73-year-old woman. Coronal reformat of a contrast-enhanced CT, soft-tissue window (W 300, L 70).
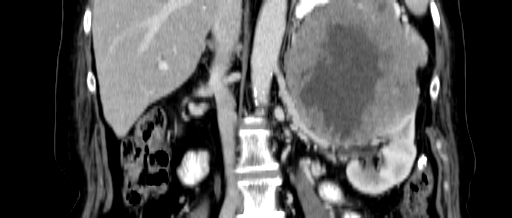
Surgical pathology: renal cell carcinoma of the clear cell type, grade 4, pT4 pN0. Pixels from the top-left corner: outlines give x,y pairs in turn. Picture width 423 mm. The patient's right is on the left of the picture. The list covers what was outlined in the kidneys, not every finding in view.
The region outlined for the mass in the left kidney is seen; outline (322,6,381,6,387,9,397,22,401,34,400,41,396,43,388,51,388,81,390,83,399,87,417,91,418,101,414,111,400,118,388,132,367,144,353,144,348,150,340,153,331,147,320,147,291,120,291,104,293,98,288,86,284,62,291,47,292,37,306,15). The picture shows the left kidney, outline (415,112,416,155,407,178,374,196,362,193,352,186,346,175,345,164,338,156,338,152,341,154,348,150,353,145,367,145,388,132,401,118).